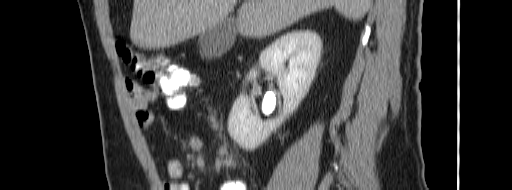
Delayed-phase CT, sagittal reformat, soft-tissue window (W 400, L 50).
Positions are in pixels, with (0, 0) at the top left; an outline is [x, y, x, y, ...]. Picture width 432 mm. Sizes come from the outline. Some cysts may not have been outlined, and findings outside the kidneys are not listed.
[{"finding": "right kidney", "outline": "[293, 30, 314, 30, 320, 36, 322, 51, 307, 94, 294, 112, 258, 147, 251, 150, 239, 147, 228, 133, 228, 117, 237, 95, 242, 90, 247, 92, 251, 87, 249, 83, 244, 85, 244, 80, 250, 68, 257, 64, 260, 51, 284, 33]"}]